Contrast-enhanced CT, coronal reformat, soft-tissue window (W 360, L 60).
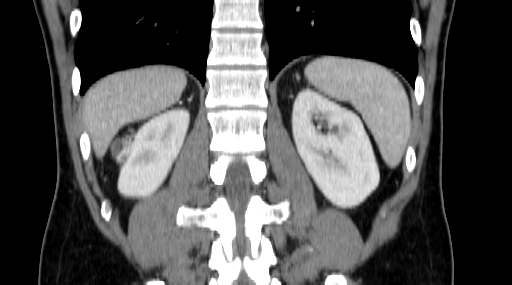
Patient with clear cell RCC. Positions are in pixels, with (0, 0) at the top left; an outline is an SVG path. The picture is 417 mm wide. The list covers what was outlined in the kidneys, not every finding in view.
The edge of the region outlined for the tumor in the right kidney is seen; outline M120 138L129 141L131 145L128 158L122 164L116 161L112 151V142Z. The picture shows the right kidney, outline M175 107L184 108L190 114L189 125L179 152L160 186L151 195L141 198L123 195L117 186L121 166L129 158L131 138L137 129L160 113Z. Left kidney: 106 mm in long axis; outline M302 89H312L353 111L364 126L379 176L376 189L354 207H339L332 204L321 193L299 155L292 130V111L297 93Z.